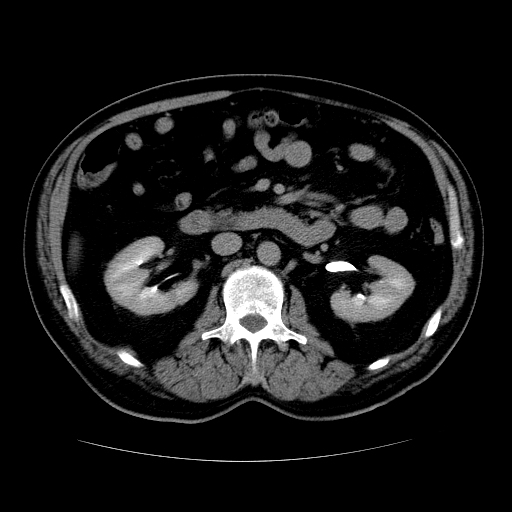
Picture 1: Delayed-phase CT, axial slice, soft-tissue window (W 300, L 70).
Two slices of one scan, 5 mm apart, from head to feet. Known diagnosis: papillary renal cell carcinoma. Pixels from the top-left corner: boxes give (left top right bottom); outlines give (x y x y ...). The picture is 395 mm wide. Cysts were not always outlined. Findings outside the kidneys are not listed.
FINDINGS:
1. Right kidney (part 1 of 2): outline (146 236 156 236 164 243 163 253 172 247 174 251 171 256 163 257 171 260 167 267 157 273 151 272 148 285 159 283 159 289 166 291 191 273 198 285 194 296 183 304 164 313 138 315 113 301 104 283 104 272 107 262 126 245).
2. The picture shows the right kidney (part 2 of 2), outline (176 272 180 273 164 281 162 281 164 277).
3. The picture shows the left kidney (part 1 of 2), 7 mm in long axis; box (350 266 358 271).
4. Left kidney (part 2 of 2): outline (378 255 401 264 410 272 414 286 411 295 393 314 376 321 352 324 335 316 330 298 332 292 342 283 352 293 363 293 364 282 379 278 379 275 366 270 369 256).
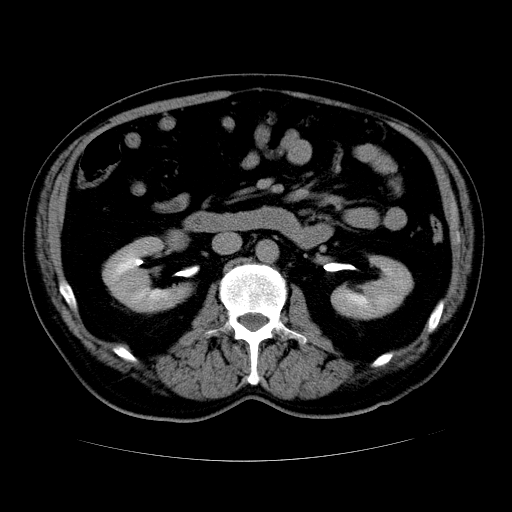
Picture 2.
FINDINGS:
1. Right kidney (part 1 of 2): outline (173 228 184 230 189 239 185 249 156 258 148 257 140 265 151 268 161 265 159 275 151 276 154 287 163 289 174 283 193 282 194 287 191 296 169 309 148 314 129 309 110 295 102 279 102 269 113 253 140 237 161 237).
2. Right kidney (part 2 of 2): 14 × 8 mm; outline (187 268 189 269 190 277 173 276 175 271 180 269).
3. The picture shows the left kidney (part 1 of 2), 7 mm in long axis; box (349 265 357 270).
4. The picture shows the left kidney (part 2 of 2), 66 × 48 mm, about 95 HU; outline (367 255 380 255 401 262 410 273 413 286 396 309 382 317 356 320 342 316 333 309 331 296 335 287 345 282 351 286 378 278 378 269 369 266).